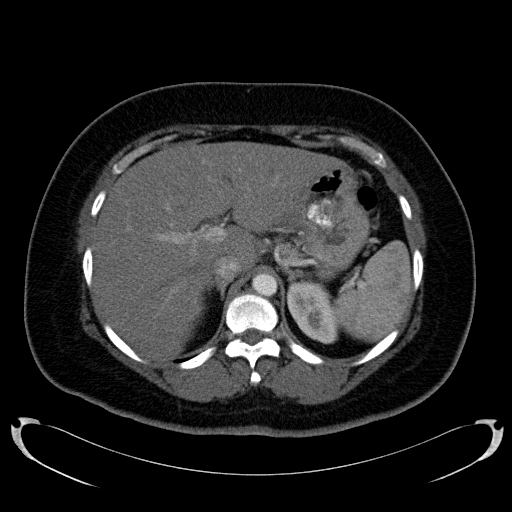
TECHNIQUE: Contrast-enhanced CT, axial slice, soft-tissue window.
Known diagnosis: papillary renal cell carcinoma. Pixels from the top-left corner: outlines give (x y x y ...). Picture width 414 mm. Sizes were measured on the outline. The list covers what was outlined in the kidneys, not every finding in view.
FINDINGS: The picture shows the left kidney, 59 mm in long axis; outline (307 281 326 288 339 331 335 342 323 343 301 332 288 309 289 284).